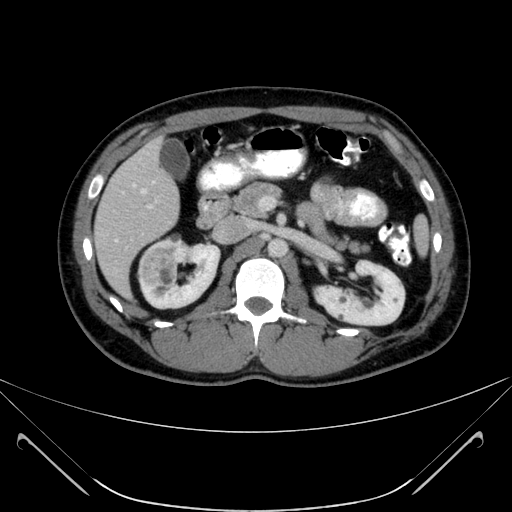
Picture 1: Axial slice of a venous-phase CT, soft-tissue window.
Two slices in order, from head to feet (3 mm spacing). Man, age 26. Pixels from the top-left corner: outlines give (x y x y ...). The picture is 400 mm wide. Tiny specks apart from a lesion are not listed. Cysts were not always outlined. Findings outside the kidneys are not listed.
| Finding | Details | Position |
|---|---|---|
| Tumor in the upper pole of the right kidney | 35 × 32 mm | outline (158 248 172 253 175 256 178 265 177 270 178 274 177 278 171 285 164 288 149 286 136 275 140 260 143 254 145 252) |
| Right kidney | – | outline (169 236 174 243 181 239 189 246 200 243 216 245 220 252 216 273 198 299 179 308 160 309 144 298 137 278 149 286 164 288 175 282 179 273 187 274 195 266 179 264 173 253 158 247 144 252 139 262 143 252 150 245) |
| Left kidney | – | outline (358 260 367 260 394 272 404 287 405 297 401 311 393 322 380 325 361 325 341 321 344 317 342 313 338 314 337 319 317 302 313 290 316 286 332 284 351 289 359 297 373 300 375 295 371 276 360 276 355 279 350 277) |
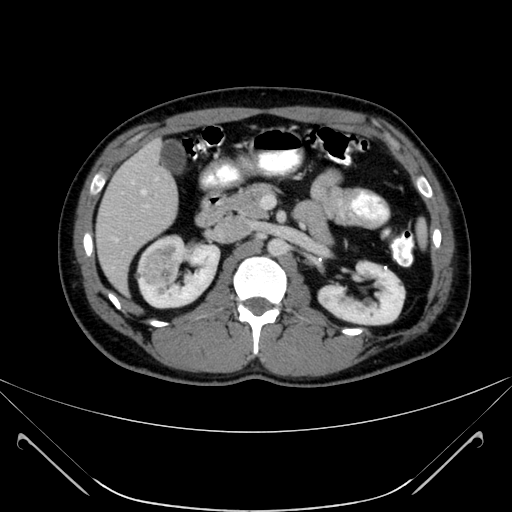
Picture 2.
| Finding | Details | Position |
|---|---|---|
| Tumor in the upper pole of the right kidney | 35 × 28 mm | outline (157 250 172 255 178 268 176 278 162 286 148 284 142 277 135 276 146 254) |
| Right kidney | – | outline (175 234 180 235 187 246 199 243 216 245 220 253 216 272 198 298 172 308 157 308 143 299 136 278 141 277 148 284 161 287 172 282 179 273 172 255 159 249 146 254 139 270 136 272 141 252 157 239) |
| Left kidney | 69 × 51 mm | outline (359 261 368 261 385 266 395 273 403 285 405 295 394 321 368 325 338 318 320 304 318 292 325 285 338 283 347 286 348 294 360 300 374 299 376 290 372 279 356 281 351 274) |
The tumor in the upper pole of the right kidney proved to be renal cell carcinoma of the clear cell type.